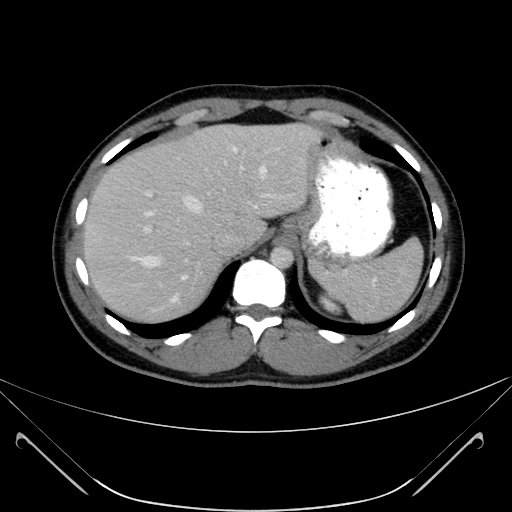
Picture 1: Axial slice of a contrast-enhanced CT (venous phase), soft-tissue window (W 360, L 60).
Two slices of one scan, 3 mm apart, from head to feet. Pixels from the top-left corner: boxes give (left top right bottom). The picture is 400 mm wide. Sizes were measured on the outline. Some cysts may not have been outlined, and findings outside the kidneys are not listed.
The left kidney is seen (2.2 × 1.1 cm); box (319 294 342 314).
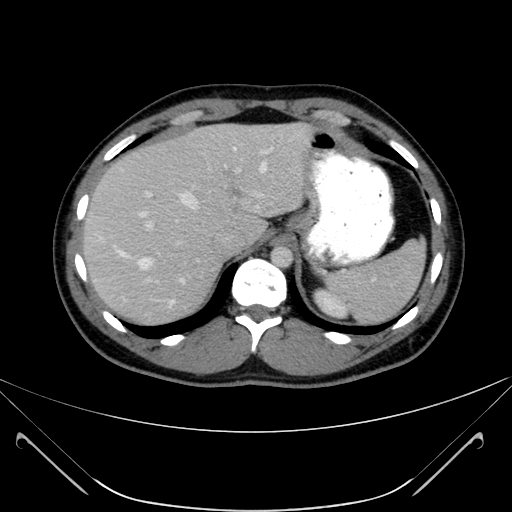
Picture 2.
The picture shows the left kidney, 3.5 cm in long axis; box (312 288 348 319).